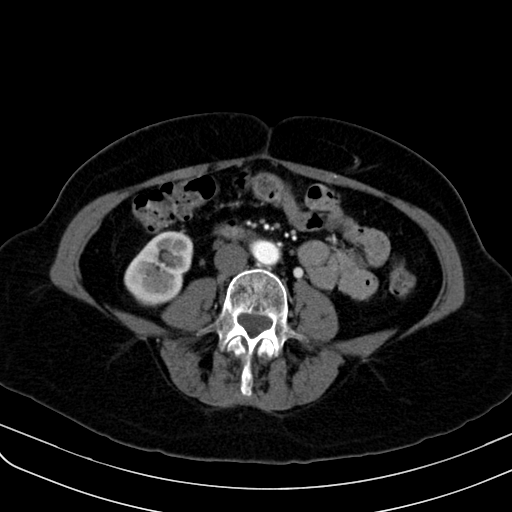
Picture 1: Arterial-phase CT, axial slice, soft-tissue window.
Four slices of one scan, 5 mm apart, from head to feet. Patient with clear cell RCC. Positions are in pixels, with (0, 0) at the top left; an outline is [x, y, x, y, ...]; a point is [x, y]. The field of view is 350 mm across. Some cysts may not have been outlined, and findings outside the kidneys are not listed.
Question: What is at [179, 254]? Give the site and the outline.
Answer: Right kidney, 57 × 39 mm; outline [163, 231, 177, 231, 189, 237, 192, 243, 191, 262, 183, 275, 180, 291, 170, 300, 159, 304, 139, 303, 124, 283, 128, 263, 148, 240].
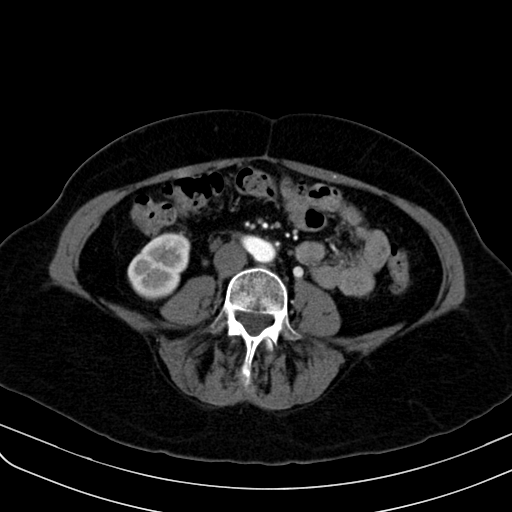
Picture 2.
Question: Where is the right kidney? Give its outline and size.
Answer: Outline [165, 233, 184, 236, 189, 239, 190, 245, 187, 267, 180, 274, 176, 289, 155, 300, 148, 300, 136, 294, 127, 277, 129, 262, 152, 238], 52 mm in long axis.
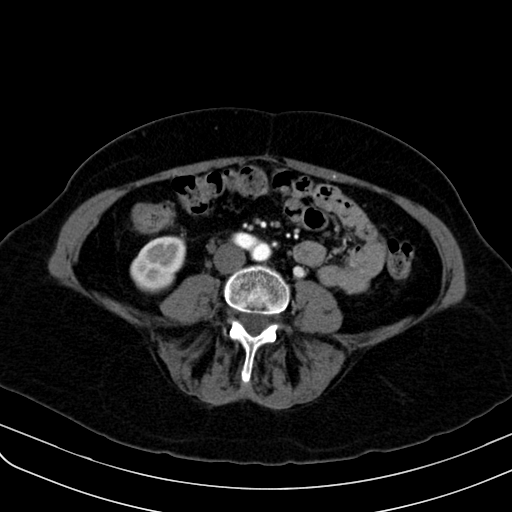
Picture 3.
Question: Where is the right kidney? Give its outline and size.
Answer: Outline [173, 236, 182, 238, 185, 245, 184, 260, 171, 285, 164, 290, 154, 293, 139, 290, 129, 272, 129, 267, 139, 249, 147, 241, 157, 237], 46 × 31 mm.
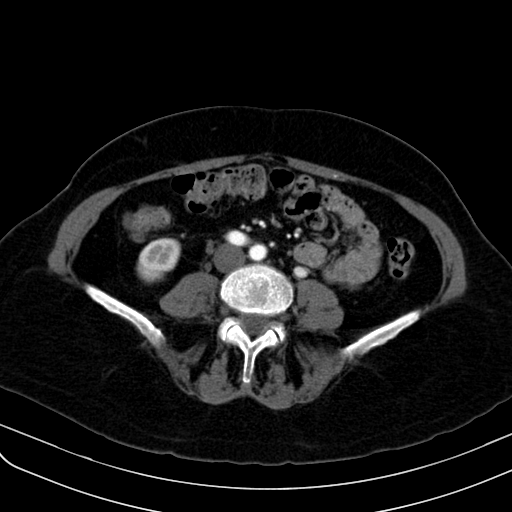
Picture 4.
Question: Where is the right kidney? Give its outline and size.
Answer: Outline [155, 239, 176, 239, 180, 245, 180, 254, 176, 266, 158, 281, 148, 283, 140, 280, 136, 270, 140, 250], 37 mm in long axis.